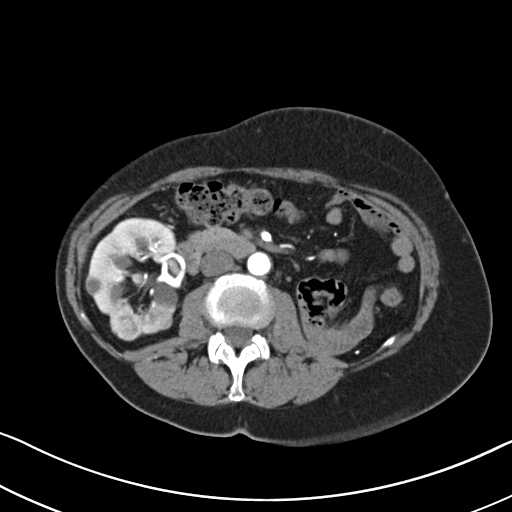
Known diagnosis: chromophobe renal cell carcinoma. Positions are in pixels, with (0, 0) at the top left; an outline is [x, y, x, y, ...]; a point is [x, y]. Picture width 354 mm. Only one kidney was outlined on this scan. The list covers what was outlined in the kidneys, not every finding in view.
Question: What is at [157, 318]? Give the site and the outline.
Answer: Right kidney, 87 × 60 mm; outline [133, 217, 149, 218, 166, 224, 175, 236, 176, 243, 170, 259, 168, 279, 173, 289, 166, 285, 158, 287, 154, 301, 167, 308, 175, 306, 168, 328, 126, 341, 112, 331, 109, 317, 96, 306, 90, 294, 100, 290, 100, 280, 94, 277, 86, 279, 95, 246, 117, 222].
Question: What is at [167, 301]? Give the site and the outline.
Answer: Outer part of the mass in the right kidney, 17 × 15 mm; outline [167, 286, 174, 290, 177, 298, 175, 306, 166, 307, 155, 303, 155, 294, 158, 287].
Arterial-phase CT, axial slice, soft-tissue window.